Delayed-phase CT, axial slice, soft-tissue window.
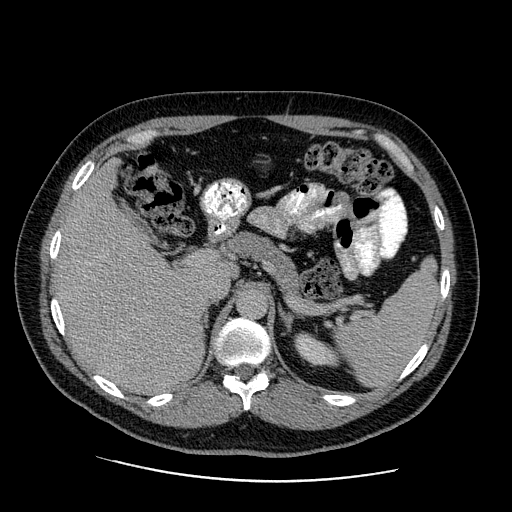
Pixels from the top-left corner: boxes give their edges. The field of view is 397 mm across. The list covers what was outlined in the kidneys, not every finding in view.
- Left kidney: 40 × 20 mm; box (left=294, top=333, right=338, bottom=365)